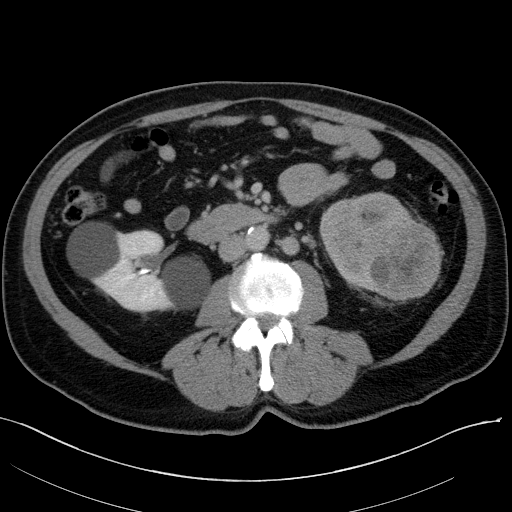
Picture 1: Contrast-enhanced CT (delayed phase), axial slice, soft-tissue window (W 350, L 50).
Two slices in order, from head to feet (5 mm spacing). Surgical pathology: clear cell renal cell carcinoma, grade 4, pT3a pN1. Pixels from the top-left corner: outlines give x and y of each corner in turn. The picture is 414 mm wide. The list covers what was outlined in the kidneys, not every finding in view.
Cyst in the middle part of the right kidney (no. 1): 4.8 × 4.5 cm, about 0 HU; <outline>89 222 105 223 116 230 121 257 119 262 106 273 90 279 79 275 71 265 67 247 71 234 78 225</outline>. The right kidney is seen; <outline>146 229 162 237 169 252 160 263 159 276 163 290 175 309 146 313 128 310 91 281 120 262 122 254 117 231 127 233</outline>. Cyst in the middle part of the right kidney (no. 2): 4.6 × 4.2 cm, averaging −5 HU; <outline>196 256 208 270 209 292 198 306 191 309 177 309 163 290 161 272 165 263 178 257</outline>. A left renal mass is seen (10.7 cm in long axis, averaging 55 HU); <outline>383 192 397 199 416 221 433 230 443 252 440 272 433 285 424 295 403 301 391 300 375 291 350 286 328 257 320 235 321 217 329 205 341 199</outline>.
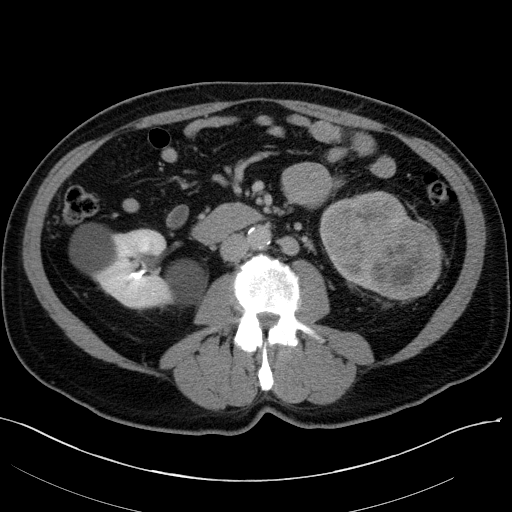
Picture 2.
The picture shows a cyst in the middle part of the right kidney (no. 1), 4.3 cm in long axis, averaging 0 HU; <outline>84 224 98 224 112 233 118 252 116 262 95 275 84 272 71 260 71 238 75 230</outline>. The picture shows the right kidney, 7.5 cm in long axis; <outline>147 228 159 232 164 237 166 252 158 263 159 274 164 278 173 303 161 308 138 310 122 305 99 287 92 276 106 270 119 259 113 233</outline>. A cyst in the middle part of the right kidney (no. 2) is seen (3.9 cm in long axis, about −5 HU); <outline>180 260 197 263 206 276 205 290 198 304 175 303 171 298 165 275 169 267</outline>. A left renal mass is seen (10.8 cm in long axis, mean 55 HU); <outline>381 191 398 199 412 220 433 228 443 254 440 274 428 292 411 300 397 300 348 283 331 262 320 236 321 217 327 206 340 199</outline>.